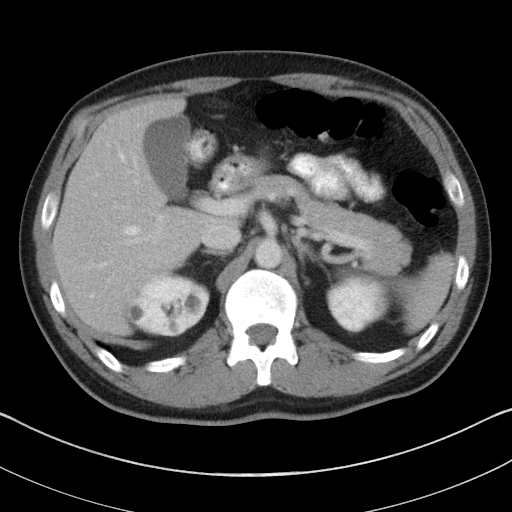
Picture 1: Contrast-enhanced CT (venous phase), axial slice, soft-tissue window.
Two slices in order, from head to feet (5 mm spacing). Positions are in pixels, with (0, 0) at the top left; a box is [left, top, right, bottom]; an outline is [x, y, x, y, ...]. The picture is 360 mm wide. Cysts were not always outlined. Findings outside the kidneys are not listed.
[{"finding": "cyst in the upper pole of the right kidney (no. 1)", "details": "12 × 11 mm", "outline": "[132, 305, 139, 305, 143, 310, 142, 317, 138, 320, 132, 320, 129, 317, 129, 309]"}, {"finding": "right kidney", "details": "60 × 44 mm", "outline": "[177, 274, 191, 278, 207, 289, 209, 299, 204, 315, 181, 334, 153, 335, 139, 330, 130, 320, 142, 318, 144, 310, 139, 304, 130, 306, 128, 317, 129, 301, 152, 277]"}, {"finding": "outer part of the cyst in the upper pole of the right kidney (no. 2)", "details": "7 mm in long axis", "box": "[170, 323, 176, 331]"}, {"finding": "left kidney", "details": "45 mm in long axis", "outline": "[354, 276, 377, 280, 382, 286, 387, 303, 385, 314, 381, 319, 356, 332, 344, 329, 336, 322, 326, 300, 326, 292, 331, 285]"}]
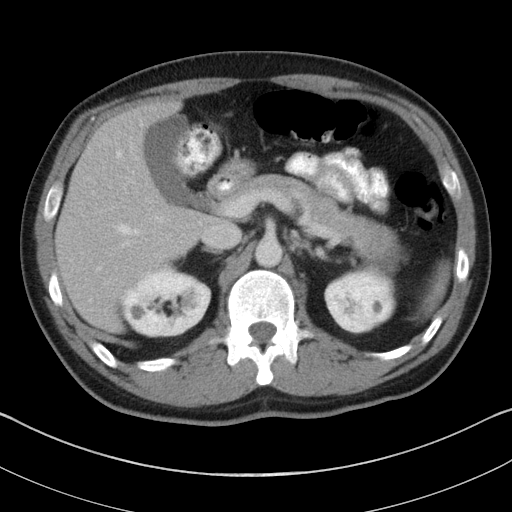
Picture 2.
[{"finding": "cyst in the upper pole of the right kidney (no. 1)", "details": "12 × 12 mm", "outline": "[135, 304, 141, 305, 145, 311, 145, 315, 138, 320, 132, 319, 130, 313, 130, 307]"}, {"finding": "right kidney", "details": "64 × 49 mm", "outline": "[168, 267, 194, 276, 209, 287, 210, 300, 202, 320, 175, 336, 149, 337, 133, 331, 124, 318, 120, 304, 125, 290, 144, 274]"}, {"finding": "left kidney", "details": "52 mm in long axis", "outline": "[370, 269, 385, 274, 394, 283, 396, 303, 393, 313, 369, 331, 353, 333, 342, 329, 325, 303, 324, 292, 327, 284, 351, 271]"}]